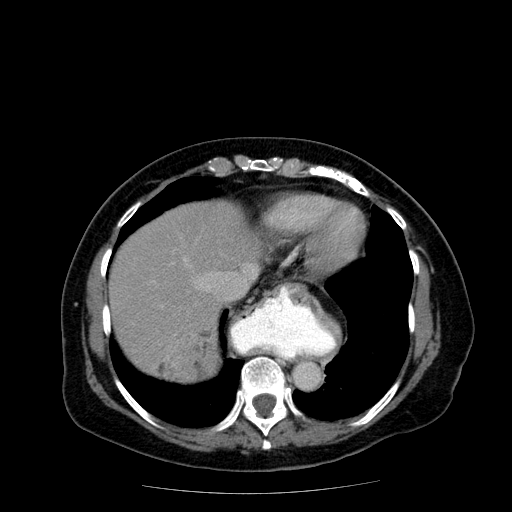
Picture 1: Axial slice of a delayed-phase CT, soft-tissue window (W 400, L 90).
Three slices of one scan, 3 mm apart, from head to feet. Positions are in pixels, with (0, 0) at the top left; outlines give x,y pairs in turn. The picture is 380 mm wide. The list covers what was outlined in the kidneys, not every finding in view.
- Outer part of the tumor in the right kidney: 3.2 × 2.0 cm; outline (191,334,203,336,214,335,218,359,214,363,207,363,193,351,187,348,180,349,178,344,184,336)
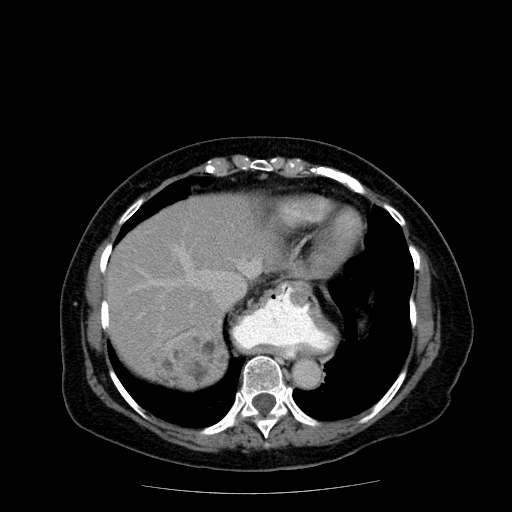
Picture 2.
- Edge of the tumor in the right kidney: 4.7 × 3.0 cm; outline (192,329,215,330,220,333,227,356,222,368,211,364,198,369,185,357,172,367,165,360,167,345,176,336)
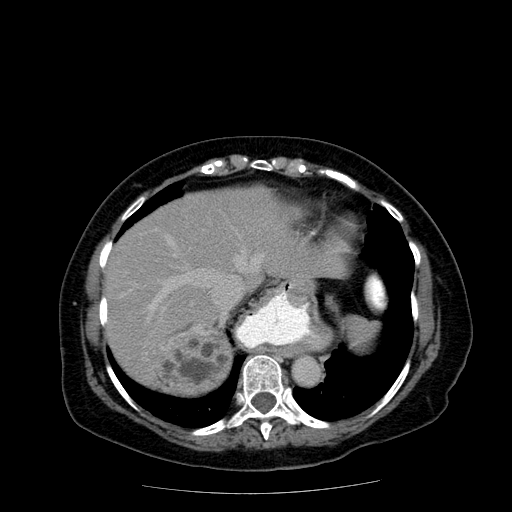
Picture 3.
- Edge of the tumor in the right kidney: 5.4 × 4.0 cm; outline (196,324,214,326,222,330,231,350,230,363,225,372,194,379,165,372,160,362,161,349,171,336)